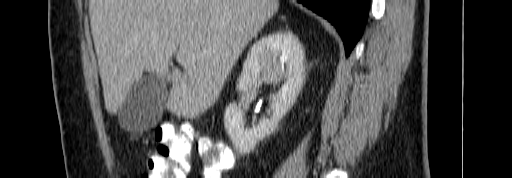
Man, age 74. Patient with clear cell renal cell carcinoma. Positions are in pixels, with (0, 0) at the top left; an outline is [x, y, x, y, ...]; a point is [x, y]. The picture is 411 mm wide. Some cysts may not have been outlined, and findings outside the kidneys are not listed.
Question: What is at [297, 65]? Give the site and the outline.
Answer: Right kidney; outline [274, 31, 290, 31, 296, 35, 305, 50, 307, 67, 305, 83, 296, 101, 282, 118, 277, 131, 258, 144, 253, 152, 241, 155, 235, 152, 223, 123, 224, 110, 228, 103, 238, 98, 236, 81, 252, 44].
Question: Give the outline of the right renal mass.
Answer: Outline [261, 44, 271, 44, 277, 47, 281, 53, 280, 57, 282, 62, 282, 73, 280, 77, 273, 80, 267, 80, 262, 77, 254, 65, 255, 53], 31 × 23 mm.
Contrast-enhanced CT (delayed phase), sagittal reformat, soft-tissue window (W 350, L 50).